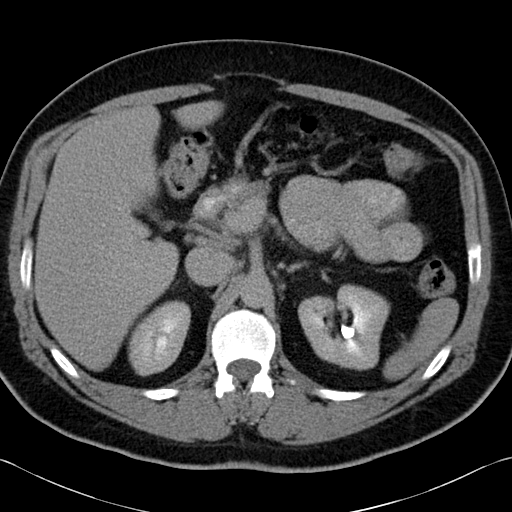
Picture 1: Axial slice of a contrast-enhanced CT (delayed phase), soft-tissue window.
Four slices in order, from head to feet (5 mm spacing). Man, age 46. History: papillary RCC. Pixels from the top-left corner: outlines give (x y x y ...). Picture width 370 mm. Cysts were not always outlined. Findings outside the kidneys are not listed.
Right kidney: 6.3 × 3.9 cm; outline (167 301 186 302 190 310 190 323 179 355 163 371 144 376 136 374 129 360 129 339 136 323 146 313). Left kidney: 7.1 cm in long axis; outline (344 284 362 286 383 297 389 304 389 310 380 333 376 364 364 369 345 367 315 354 299 320 299 303 314 296 334 299 339 286).
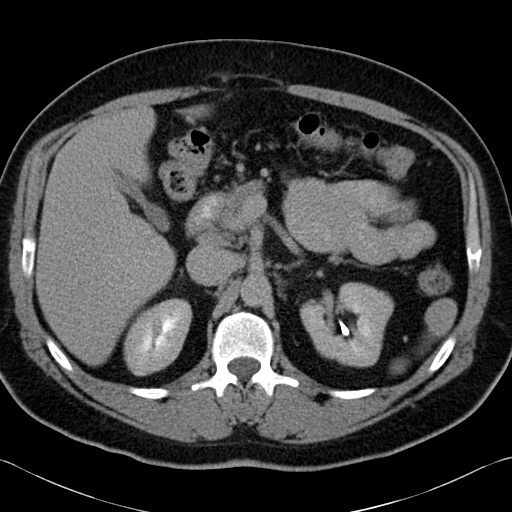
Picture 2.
Right kidney: 6.6 × 4.1 cm; outline (178 298 186 300 191 307 192 317 179 354 159 371 143 376 132 374 123 358 123 342 136 314 145 308 167 299). The left kidney is seen (6.8 cm in long axis); outline (347 282 365 283 387 293 393 302 393 308 384 328 382 345 377 361 372 365 355 366 322 356 315 349 300 316 301 305 310 299 319 299 328 292 336 297 339 286).
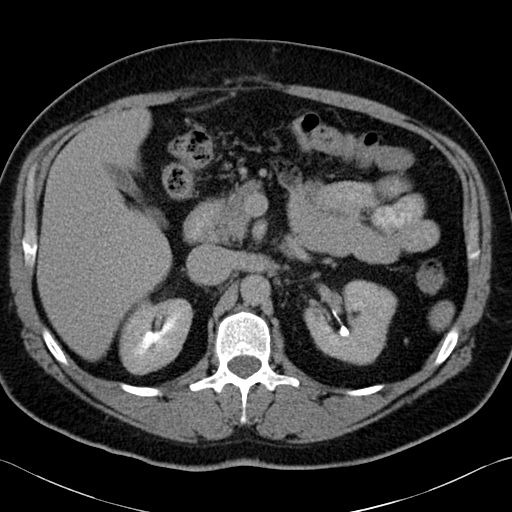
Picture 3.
The picture shows the right kidney, 6.7 × 4.6 cm; outline (169 298 186 299 193 313 180 353 156 371 138 375 128 371 120 358 119 338 122 325 130 313 144 300 155 304). The picture shows the left kidney, 6.9 × 6.2 cm; outline (354 280 383 286 396 300 385 344 374 361 365 364 347 362 324 354 315 345 303 318 304 309 310 303 320 301 322 295 330 291 339 293 342 287).
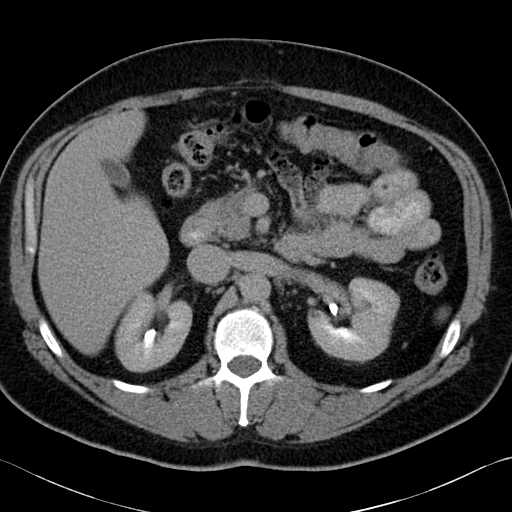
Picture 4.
Right kidney: 6.5 × 5.0 cm; outline (162 291 171 292 172 301 181 299 187 301 192 310 191 325 182 347 170 361 145 372 130 371 121 364 115 352 115 332 123 313 139 293 147 292 155 297). The left kidney is seen (7.0 × 5.7 cm); outline (356 277 386 284 400 300 386 348 374 358 362 362 326 353 315 344 307 321 310 308 330 314 323 299 339 287 347 287).